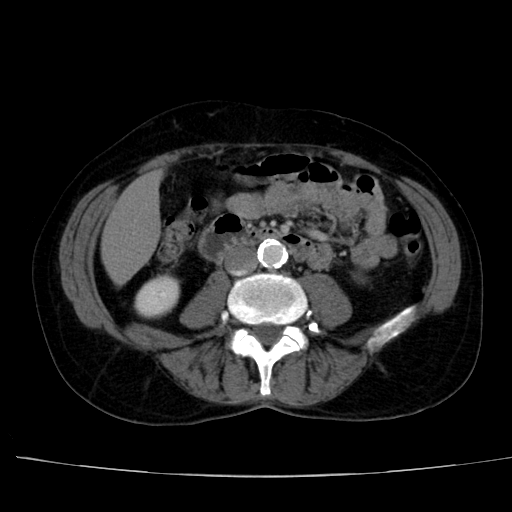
Picture 1: Axial slice of a contrast-enhanced CT, soft-tissue window (W 450, L 110).
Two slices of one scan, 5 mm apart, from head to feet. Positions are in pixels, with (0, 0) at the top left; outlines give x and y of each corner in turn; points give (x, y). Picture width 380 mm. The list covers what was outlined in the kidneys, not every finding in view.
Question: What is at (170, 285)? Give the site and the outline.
Answer: Right kidney, 41 × 30 mm, mean 160 HU; <outline>160 273 169 273 175 276 180 281 180 294 171 313 157 319 139 317 134 309 134 300 141 285</outline>.
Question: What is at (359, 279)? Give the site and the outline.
Answer: Left kidney, 12 × 8 mm, averaging 5 HU; <outline>354 272 360 272 367 277 367 280 364 283 359 283 353 279 352 274</outline>.
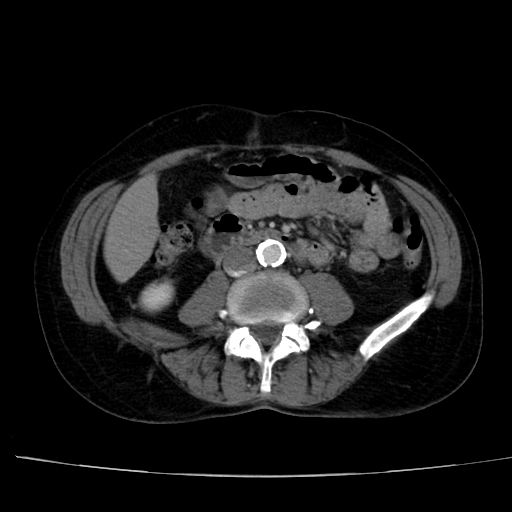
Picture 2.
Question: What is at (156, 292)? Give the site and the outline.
Answer: Right kidney, 32 × 23 mm; <outline>166 278 173 280 175 294 172 301 166 308 152 314 147 313 140 309 138 302 141 290 148 283 154 280</outline>.